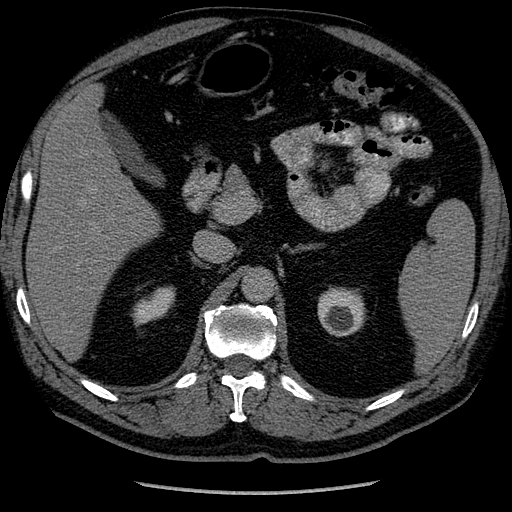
Contrast-enhanced CT (delayed phase), axial slice, soft-tissue window (W 450, L 110).
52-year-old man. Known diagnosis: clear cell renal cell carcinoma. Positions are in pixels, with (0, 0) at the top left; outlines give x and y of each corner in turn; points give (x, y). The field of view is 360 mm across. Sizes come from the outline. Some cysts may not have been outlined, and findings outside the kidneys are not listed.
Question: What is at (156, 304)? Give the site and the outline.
Answer: Right kidney, 39 × 20 mm; <outline>158 287 175 287 174 303 165 316 139 326 134 325 130 315 135 302</outline>.
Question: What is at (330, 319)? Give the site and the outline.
Answer: Left renal cyst, 21 mm in long axis; <outline>335 305 348 306 353 317 353 324 350 330 336 332 326 325 324 318 328 309</outline>.
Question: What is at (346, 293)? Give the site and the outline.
Answer: Left kidney; <outline>342 287 354 289 361 294 365 309 365 319 363 326 357 331 349 335 337 336 324 330 318 317 318 302 319 295 328 288</outline>.